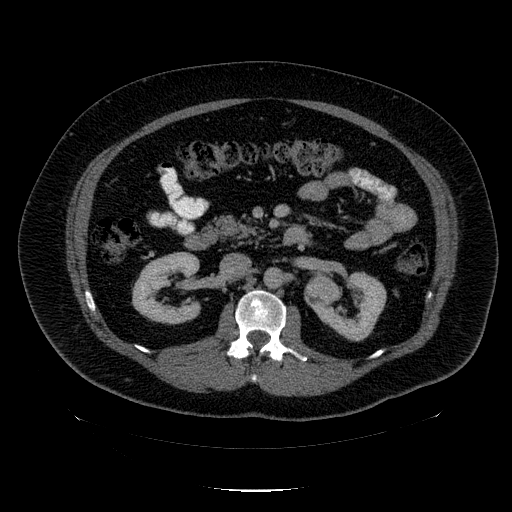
Picture 1: Contrast-enhanced CT, axial slice, soft-tissue window (W 450, L 110).
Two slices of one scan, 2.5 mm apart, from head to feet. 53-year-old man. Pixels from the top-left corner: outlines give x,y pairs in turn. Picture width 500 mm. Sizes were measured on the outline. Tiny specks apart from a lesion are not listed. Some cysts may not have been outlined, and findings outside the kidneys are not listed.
FINDINGS:
1. The right kidney is seen (79 × 71 mm); outline (175,252,187,252,193,254,199,261,199,267,194,274,196,288,183,289,176,286,175,282,185,278,179,272,169,277,172,279,170,285,159,290,156,298,164,304,177,307,188,297,193,297,200,303,199,314,193,319,174,324,156,322,142,316,131,302,132,288,141,270,152,260).
2. The picture shows a mass in the upper pole of the left kidney, 36 mm in long axis; outline (320,275,329,277,339,288,338,299,326,306,308,305,304,299,303,293,310,277).
3. Left kidney (part 1 of 2): outline (338,286,342,288,342,294,339,299,340,289).
4. The picture shows the left kidney (part 2 of 2), outline (363,272,376,277,384,286,385,305,372,332,362,340,351,341,322,322,310,306,326,307,332,303,335,308,340,304,345,308,346,316,354,316,358,310,342,275).
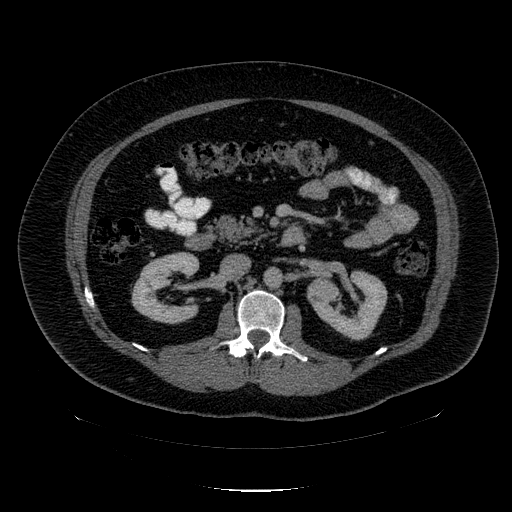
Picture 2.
FINDINGS:
1. Right kidney (part 1 of 2): 79 × 70 mm; outline (177,252,193,254,199,264,193,276,187,278,183,273,174,274,169,277,170,285,158,290,156,295,158,299,177,306,183,304,189,297,193,297,198,306,196,316,183,322,158,322,138,312,131,303,131,293,143,267,151,260).
2. The right kidney (part 2 of 2) is seen (20 × 6 mm); outline (178,283,193,283,195,285,192,289,187,290,177,288,175,286).
3. A mass in the upper pole of the left kidney is seen (33 × 27 mm); outline (320,277,330,280,336,284,339,292,336,299,325,304,314,304,307,299,307,287,312,280).
4. The picture shows the left kidney, outline (354,270,362,270,377,277,384,284,387,293,384,309,372,333,358,340,343,336,318,316,310,303,325,305,336,299,341,293,342,295,340,301,345,308,341,312,350,316,351,310,356,311,357,307,349,293,343,287,340,276,345,272,349,276).
IMPRESSION: Pathology of the mass in the upper pole of the left kidney: clear cell renal cell carcinoma.